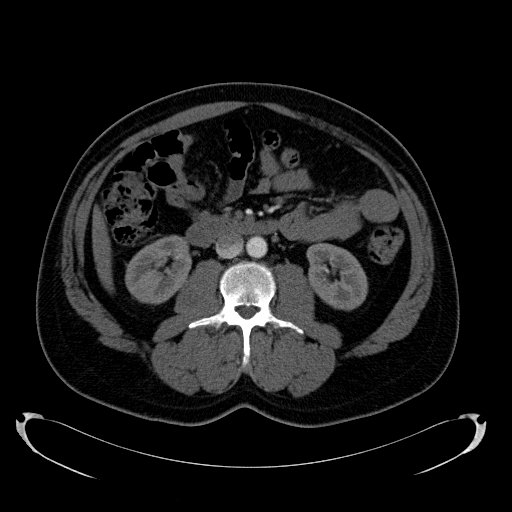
Picture 1: Axial slice of a contrast-enhanced CT (arterial phase), soft-tissue window (W 450, L 110).
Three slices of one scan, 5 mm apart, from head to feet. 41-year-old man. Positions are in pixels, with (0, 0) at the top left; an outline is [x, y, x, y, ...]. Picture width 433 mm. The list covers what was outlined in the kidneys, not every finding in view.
Right kidney: 66 × 48 mm; outline [169, 235, 182, 237, 188, 245, 192, 261, 183, 285, 167, 301, 158, 304, 138, 301, 125, 283, 127, 263, 138, 250, 155, 240]. The picture shows the left kidney, 66 × 45 mm; outline [328, 243, 347, 250, 356, 257, 367, 283, 364, 301, 356, 308, 336, 309, 322, 301, 310, 286, 308, 277, 310, 263, 306, 254, 311, 245].
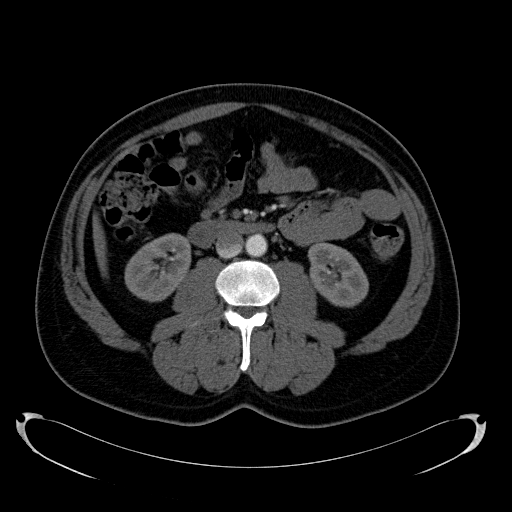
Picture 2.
The picture shows the right kidney, 66 × 47 mm; outline [168, 233, 184, 236, 190, 244, 191, 261, 184, 279, 176, 289, 159, 301, 147, 301, 131, 293, 125, 283, 124, 273, 127, 263, 138, 249]. The left kidney is seen (63 × 43 mm); outline [330, 243, 347, 250, 356, 258, 368, 282, 367, 293, 362, 301, 351, 307, 334, 305, 318, 293, 310, 278, 308, 252, 311, 245].
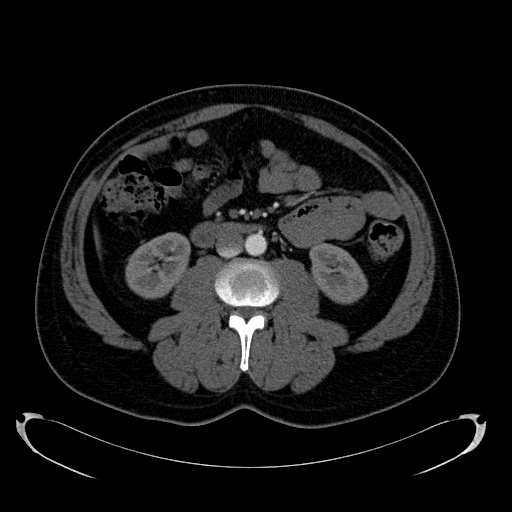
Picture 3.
The picture shows the right kidney, 64 mm in long axis; outline [167, 232, 175, 232, 184, 235, 189, 242, 190, 254, 187, 266, 176, 285, 168, 293, 156, 298, 145, 298, 133, 292, 125, 276, 125, 268, 130, 255, 145, 242]. The left kidney is seen (60 × 39 mm); outline [327, 243, 346, 250, 364, 274, 367, 287, 364, 295, 349, 303, 337, 302, 326, 296, 312, 276, 310, 247].